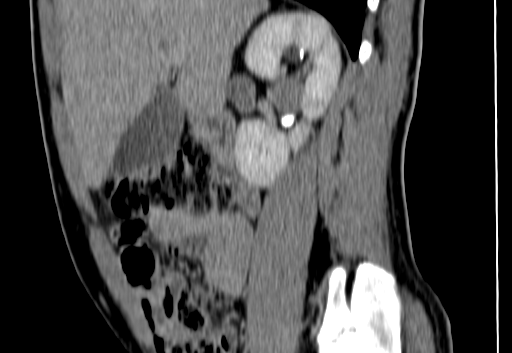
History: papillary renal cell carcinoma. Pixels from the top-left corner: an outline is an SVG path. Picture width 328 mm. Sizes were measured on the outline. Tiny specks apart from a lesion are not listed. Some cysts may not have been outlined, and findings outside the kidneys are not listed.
FINDINGS: The right kidney is seen; outline M282 11H314L330 23L337 38L342 64L337 88L326 113L315 123L306 144L291 157L287 168L276 183L266 188L257 187L248 183L236 166V131L243 119L260 117L264 106L267 107L269 103L274 109L279 125L280 113H292L299 108L304 88L294 77H277L268 81L252 74L245 61L248 39L256 26L268 15Z.
Sagittal reformat of a delayed-phase CT, soft-tissue window (W 300, L 70).